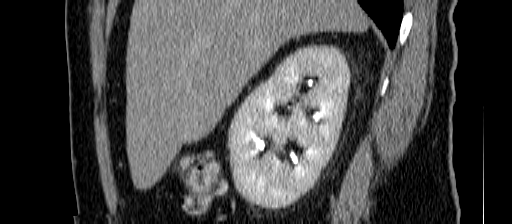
TECHNIQUE: Contrast-enhanced CT (delayed phase), sagittal reformat, soft-tissue window (W 360, L 60).
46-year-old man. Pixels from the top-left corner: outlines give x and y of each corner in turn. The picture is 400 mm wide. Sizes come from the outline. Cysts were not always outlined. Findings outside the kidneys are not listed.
FINDINGS: Right kidney: 140 × 83 mm; <outline>303 45 334 45 345 55 350 78 344 119 332 155 313 187 288 207 271 210 250 203 241 197 234 185 228 158 228 128 236 109 254 87 273 73 286 55</outline>.